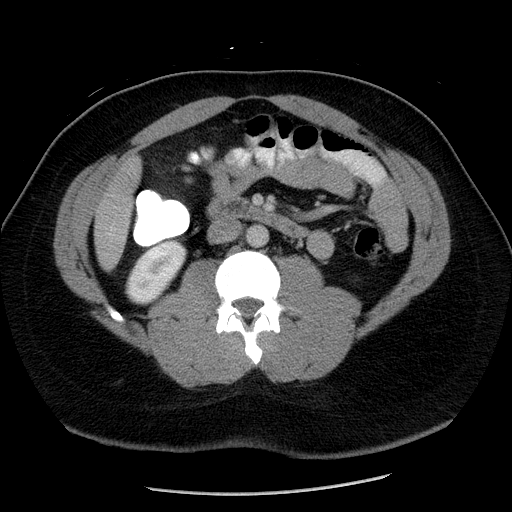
Picture 1: Venous-phase CT, axial slice, soft-tissue window.
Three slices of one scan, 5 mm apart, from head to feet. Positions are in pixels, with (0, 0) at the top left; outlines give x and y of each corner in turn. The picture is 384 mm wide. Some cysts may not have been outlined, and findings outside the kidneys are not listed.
- Right kidney: 58 mm in long axis; <outline>165 241 179 242 186 250 185 259 168 287 150 303 131 302 125 293 125 284 136 260 147 249</outline>
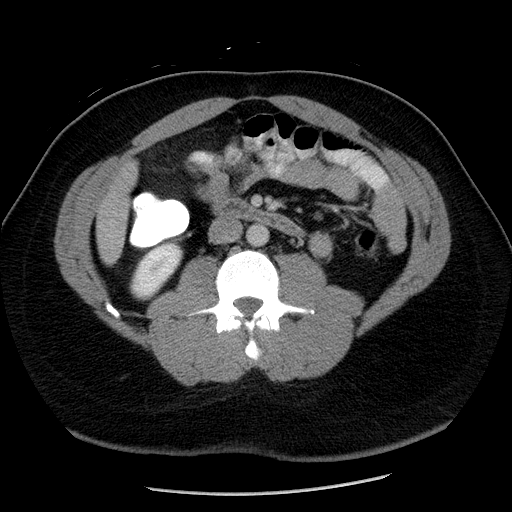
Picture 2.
- Right kidney: 52 × 26 mm; <outline>163 243 178 244 182 250 182 258 160 290 149 299 133 297 129 286 139 259</outline>
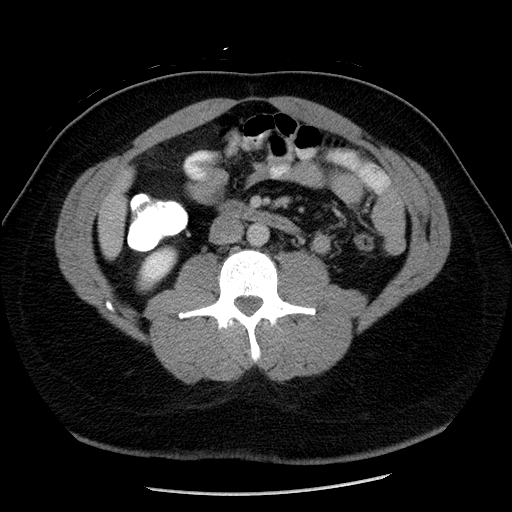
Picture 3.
- Right kidney: 42 mm in long axis; <outline>164 246 174 247 177 252 177 259 170 272 152 289 146 291 137 290 136 281 138 271 146 256</outline>